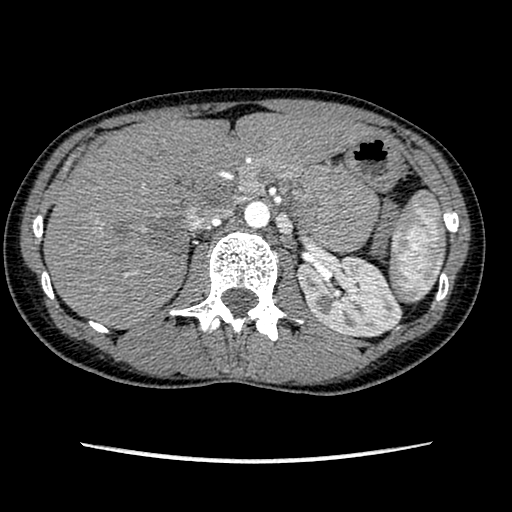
Picture 1: Axial slice of an arterial-phase CT, soft-tissue window.
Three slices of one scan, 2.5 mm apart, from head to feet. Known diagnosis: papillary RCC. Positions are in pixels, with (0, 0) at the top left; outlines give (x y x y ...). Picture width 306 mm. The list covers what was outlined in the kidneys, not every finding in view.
FINDINGS: The picture shows the left kidney, 6.8 × 4.6 cm; outline (346 257 362 258 377 268 383 275 390 293 400 307 399 320 392 328 372 336 342 334 329 328 316 319 307 305 297 276 299 266 307 263 312 267 321 268 327 263 339 262).
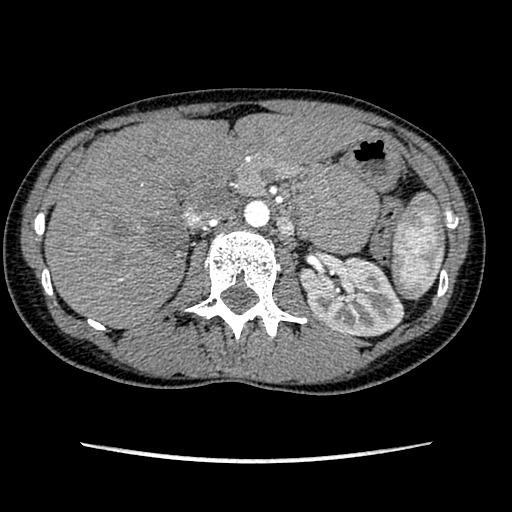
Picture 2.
FINDINGS: Left kidney: 6.7 cm in long axis; outline (351 257 373 263 383 272 402 305 402 318 392 328 377 335 340 333 317 318 311 311 300 278 302 268 319 271 332 261 343 261).
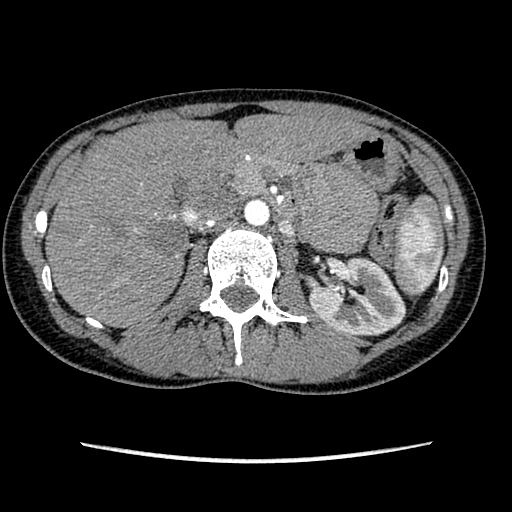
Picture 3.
FINDINGS: The picture shows the left kidney, 6.2 × 4.6 cm; outline (365 258 382 268 404 304 403 318 399 324 379 334 348 334 336 330 320 319 312 308 307 278 319 280 322 273 329 275 331 261).